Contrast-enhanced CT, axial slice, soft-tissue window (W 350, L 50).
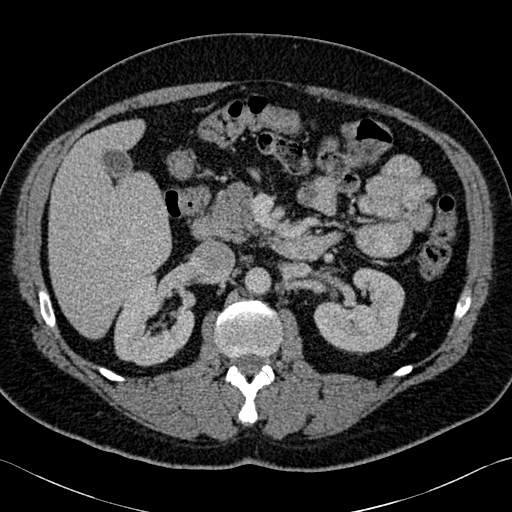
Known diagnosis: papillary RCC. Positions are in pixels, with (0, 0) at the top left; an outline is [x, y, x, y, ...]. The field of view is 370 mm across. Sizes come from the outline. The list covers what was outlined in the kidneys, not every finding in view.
- Right kidney: 6.5 × 5.5 cm; outline [154, 276, 157, 283, 163, 280, 167, 282, 171, 294, 164, 299, 159, 311, 146, 320, 145, 326, 150, 333, 156, 335, 165, 327, 169, 328, 175, 320, 170, 313, 184, 303, 189, 305, 194, 323, 186, 344, 173, 356, 162, 362, 140, 365, 117, 356, 114, 333, 123, 305, 140, 280]
- Left kidney (part 1 of 2): 1.1 cm in long axis; outline [346, 288, 350, 288, 354, 294, 351, 302, 348, 302, 346, 300, 344, 292]
- Left kidney (part 2 of 2): 6.9 cm in long axis; outline [360, 269, 371, 269, 384, 273, 399, 282, 404, 292, 394, 335, 387, 345, 373, 351, 362, 353, 337, 348, 321, 334, 313, 318, 314, 311, 320, 304, 326, 302, 335, 302, 350, 309, 355, 305, 371, 303, 368, 292, 359, 290, 353, 278]